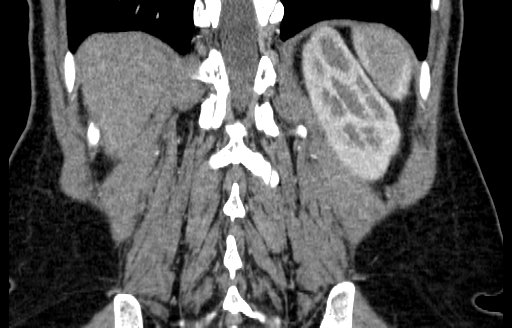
Arterial-phase CT, coronal reformat, soft-tissue window (W 350, L 50).
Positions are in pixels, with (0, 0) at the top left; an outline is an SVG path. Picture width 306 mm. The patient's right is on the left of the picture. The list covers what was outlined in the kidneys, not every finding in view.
Left kidney: outline M316 25H329L339 33L366 76L392 109L399 132L398 143L383 174L374 179H364L342 164L331 147L312 105L302 69V54Z.